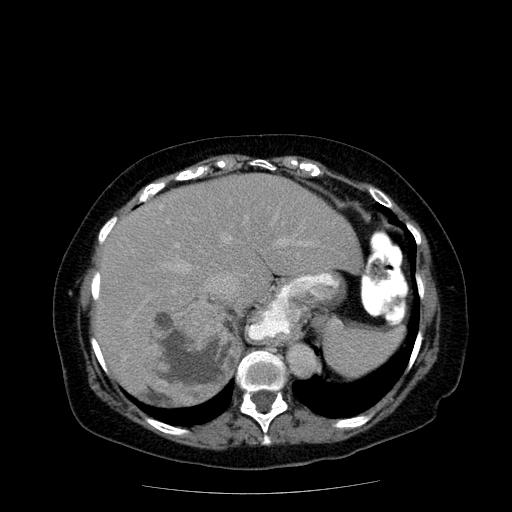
Picture 1: Axial slice of a contrast-enhanced CT (delayed phase), soft-tissue window (W 400, L 90).
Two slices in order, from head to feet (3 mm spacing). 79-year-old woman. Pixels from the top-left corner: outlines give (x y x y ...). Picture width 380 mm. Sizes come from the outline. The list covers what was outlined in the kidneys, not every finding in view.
The picture shows a right renal mass, 74 mm in long axis, mean 70 HU; outline (199 299 217 304 223 310 225 324 242 346 241 355 231 376 221 384 198 385 194 388 168 384 154 369 149 329 150 319 159 312 182 310).
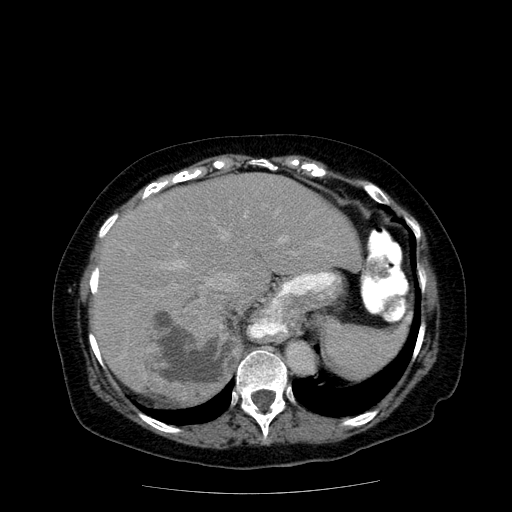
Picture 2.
Right renal mass: 74 × 71 mm, about 70 HU; outline (207 295 220 301 224 308 226 323 242 342 241 355 230 377 222 383 203 385 194 389 168 384 153 371 151 365 151 341 148 327 151 315 160 310 181 308 200 296).
Pathology of the right renal mass: clear cell renal cell carcinoma.